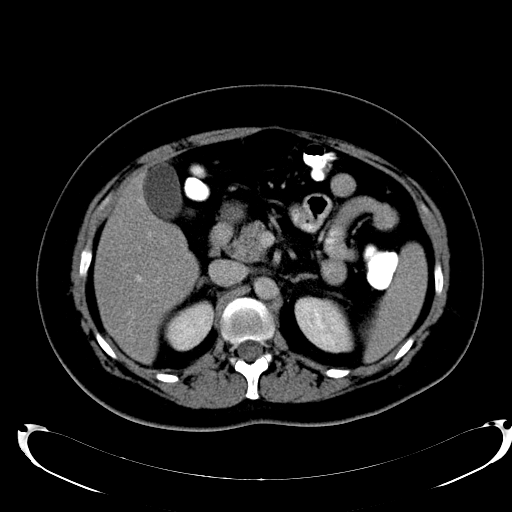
Contrast-enhanced CT, axial slice, soft-tissue window (W 300, L 70).
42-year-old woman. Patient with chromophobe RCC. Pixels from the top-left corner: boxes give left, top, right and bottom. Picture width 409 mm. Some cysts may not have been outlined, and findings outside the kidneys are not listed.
- Right kidney: 47 × 32 mm; <box>164 300 213 350</box>
- Left kidney: 59 mm in long axis; <box>294 297 352 352</box>